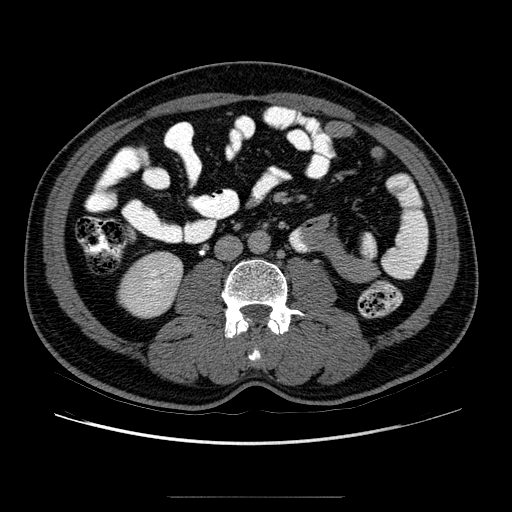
Picture 1: Axial slice of a contrast-enhanced CT (delayed phase), soft-tissue window (W 450, L 110), mean of 5 thin slices.
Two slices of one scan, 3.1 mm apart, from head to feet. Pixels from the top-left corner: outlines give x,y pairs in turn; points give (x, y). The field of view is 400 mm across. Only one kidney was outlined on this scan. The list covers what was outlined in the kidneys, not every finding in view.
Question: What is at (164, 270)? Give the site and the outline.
Answer: Right kidney, 59 mm in long axis; outline (172,253,180,259,182,272,170,307,150,318,132,315,117,299,123,276,133,262,147,254).
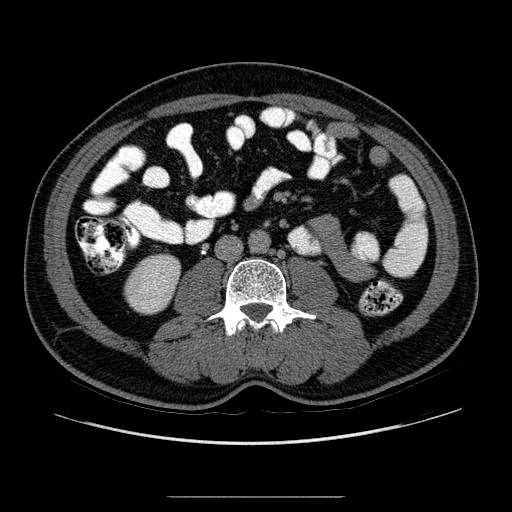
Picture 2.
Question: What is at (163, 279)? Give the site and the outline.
Answer: Right kidney, 53 × 38 mm; outline (151,255,172,255,180,263,180,274,167,305,153,314,134,311,124,296,124,285,133,267).